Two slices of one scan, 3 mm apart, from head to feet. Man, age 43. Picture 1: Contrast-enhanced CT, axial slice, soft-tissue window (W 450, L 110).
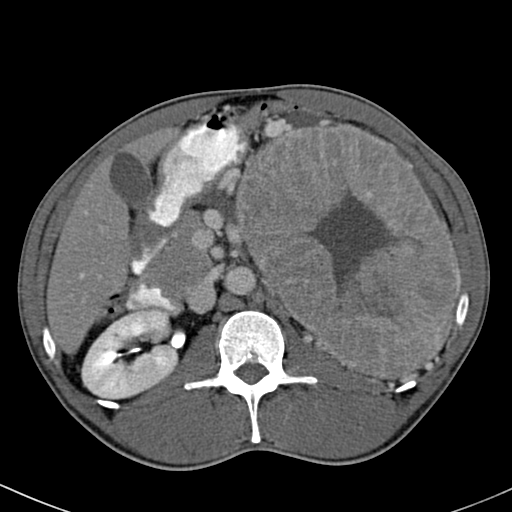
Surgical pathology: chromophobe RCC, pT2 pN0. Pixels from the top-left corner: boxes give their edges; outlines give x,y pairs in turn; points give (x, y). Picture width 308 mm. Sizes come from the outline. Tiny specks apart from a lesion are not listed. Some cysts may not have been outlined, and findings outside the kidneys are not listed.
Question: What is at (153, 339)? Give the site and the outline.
Answer: Right kidney, 67 mm in long axis; outline (157,309,166,313,172,328,172,343,178,356,171,374,144,392,129,398,97,397,83,385,81,378,83,358,93,340,108,325,123,315,140,310).
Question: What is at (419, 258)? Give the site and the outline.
Answer: Region outlined for the mass in the left kidney (part 1 of 2); outline (335,123,353,127,364,137,365,145,360,155,363,160,365,159,365,169,360,182,364,186,369,184,373,190,382,196,385,194,392,196,394,192,398,196,409,192,413,193,418,188,448,229,458,264,459,288,451,310,449,333,439,352,423,368,403,377,381,379,346,368,326,351,319,348,313,334,289,314,276,294,265,282,244,242,242,227,236,218,236,195,245,162,250,154,267,140,282,135,289,128).
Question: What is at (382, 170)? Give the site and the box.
Answer: Region outlined for the mass in the left kidney (part 2 of 2); box (left=378, top=163, right=384, bottom=175).
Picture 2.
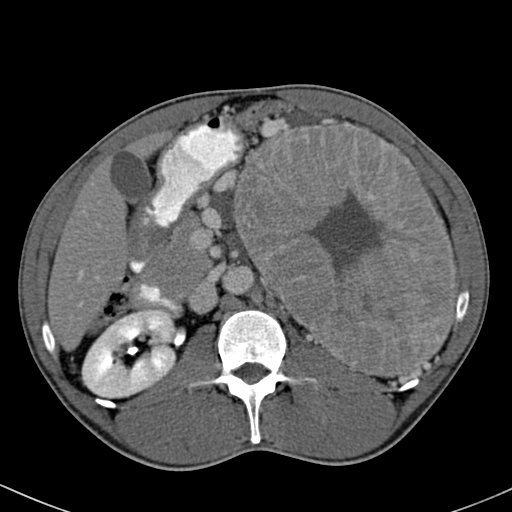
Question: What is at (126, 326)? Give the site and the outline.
Answer: Right kidney, 67 mm in long axis; outline (147,309,160,309,170,315,176,328,173,347,176,359,162,379,123,398,100,397,83,384,81,368,87,350,113,322,127,314).
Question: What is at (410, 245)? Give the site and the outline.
Answer: Region outlined for the mass in the left kidney (part 1 of 2); outline (331,121,349,123,367,136,360,143,363,147,359,161,368,169,364,171,364,182,374,186,379,194,388,193,387,191,410,192,418,189,429,197,449,238,458,285,451,305,449,332,438,352,422,367,393,377,380,377,350,369,318,344,312,333,290,314,272,290,265,286,239,237,233,217,233,194,250,149,289,127).
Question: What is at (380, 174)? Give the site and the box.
Answer: Region outlined for the mass in the left kidney (part 2 of 2); box (left=375, top=173, right=382, bottom=176).